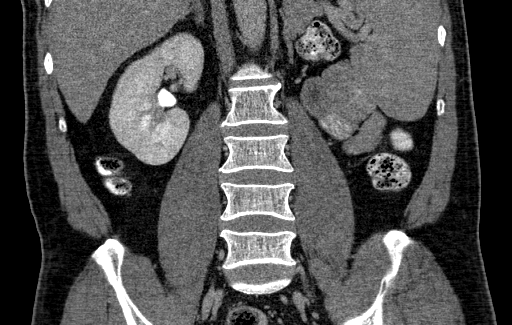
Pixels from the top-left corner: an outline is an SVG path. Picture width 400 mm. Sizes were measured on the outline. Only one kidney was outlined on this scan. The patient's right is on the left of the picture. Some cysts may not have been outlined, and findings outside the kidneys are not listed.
- Right kidney: 107 × 64 mm, about 180 HU; outline M179 33H188L200 41L204 54L202 72L195 89L190 92L184 91L178 77L163 79L160 85L168 87L173 81L177 85L172 93L177 105L187 114L188 129L180 149L171 160L157 165L145 163L121 145L110 128L109 109L112 94L127 66Z
Delayed-phase CT, coronal reformat, soft-tissue window (W 450, L 110).